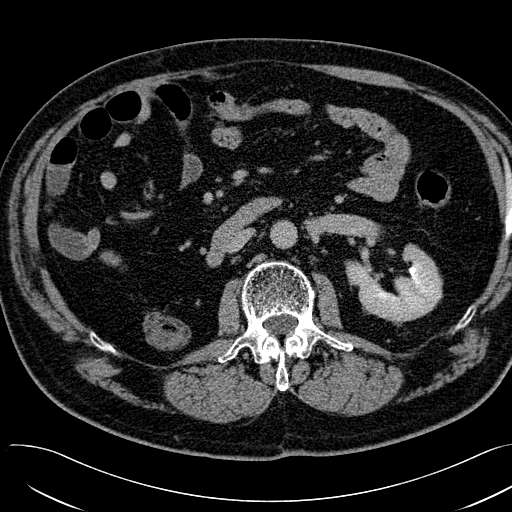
Picture 1: Axial slice of a delayed-phase CT, soft-tissue window (W 350, L 50).
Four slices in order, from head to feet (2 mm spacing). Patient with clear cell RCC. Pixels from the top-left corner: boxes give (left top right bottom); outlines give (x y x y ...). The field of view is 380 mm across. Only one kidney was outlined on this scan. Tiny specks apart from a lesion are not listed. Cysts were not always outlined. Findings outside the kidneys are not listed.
The left kidney (part 1 of 2) is seen (6 × 4 mm); box (387 249 394 255). Left kidney (part 2 of 2): averaging 115 HU; outline (411 244 434 261 443 282 442 297 432 310 398 323 366 312 359 299 358 287 349 282 346 262 361 263 362 256 368 254 374 272 383 274 379 280 383 289 395 293 395 277 409 276 407 270 411 263 403 261 402 254 404 246).
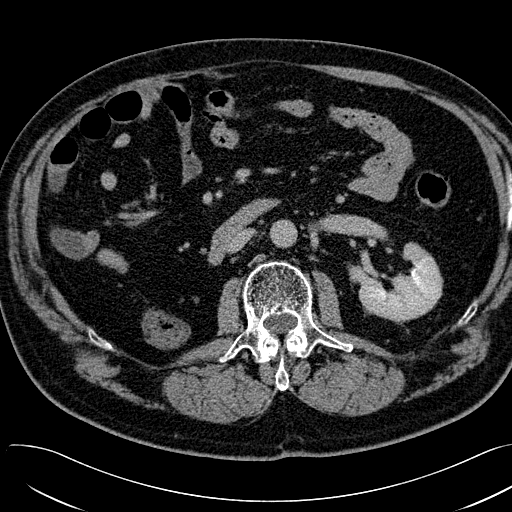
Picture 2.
The picture shows the left kidney (part 1 of 2), 5 × 4 mm; box (386 248 392 252). The picture shows the left kidney (part 2 of 2), about 110 HU; outline (409 242 417 244 433 256 443 284 442 294 433 308 417 317 400 322 366 311 359 297 360 284 350 278 350 266 360 266 363 259 367 257 374 269 390 278 400 272 408 275 412 264 401 255 404 244).
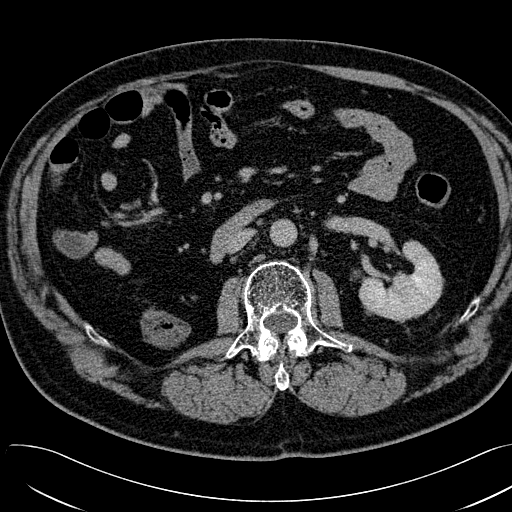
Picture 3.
The picture shows the left kidney, 68 mm in long axis, averaging 110 HU; outline (415 240 434 256 443 279 440 297 426 312 402 321 368 312 359 297 362 278 354 277 353 270 359 270 362 275 367 275 363 270 363 264 368 260 374 268 389 277 393 276 400 271 408 274 413 269 412 264 394 252 387 252 385 249 393 245 400 251 405 242).
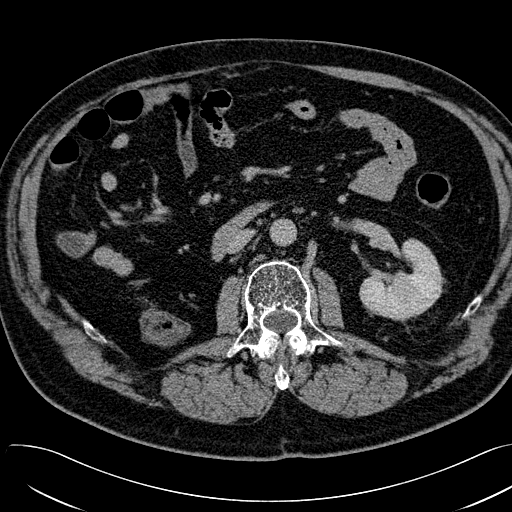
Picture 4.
The left kidney (part 1 of 2) is seen (4 × 3 mm); box (386 262 390 267). The left kidney (part 2 of 2) is seen (65 × 56 mm, averaging 105 HU); outline (417 239 434 254 444 280 440 296 421 313 404 320 370 312 359 294 363 280 370 275 366 266 392 274 400 270 411 273 406 261 385 249 392 242 399 249 405 240).